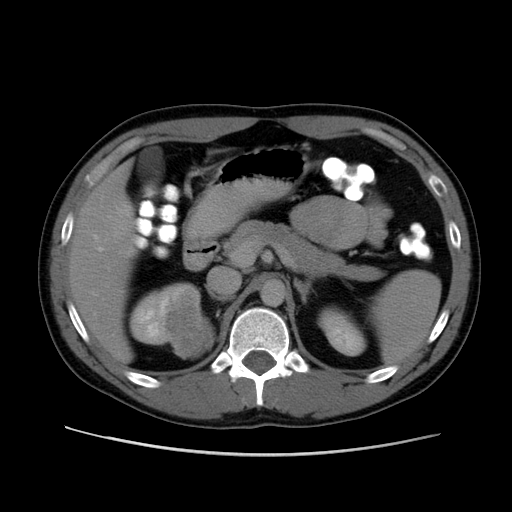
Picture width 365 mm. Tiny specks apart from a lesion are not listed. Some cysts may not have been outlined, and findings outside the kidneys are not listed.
The picture shows the right kidney, about 140 HU. Right renal mass: 46 × 34 mm, about 85 HU. The left kidney is seen (43 × 25 mm).
Pathology of the right renal mass: renal cell carcinoma of the clear cell type.
Contrast-enhanced CT, axial slice, soft-tissue window (W 450, L 110).